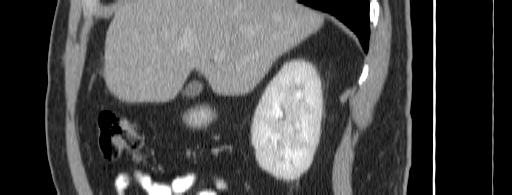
Contrast-enhanced CT, sagittal reformat, soft-tissue window (W 400, L 40).
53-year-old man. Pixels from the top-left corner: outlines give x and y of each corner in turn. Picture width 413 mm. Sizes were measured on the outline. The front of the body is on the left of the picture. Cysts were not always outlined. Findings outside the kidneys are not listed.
The right kidney is seen (101 × 57 mm, mean 155 HU); <outline>290 59 304 59 314 65 321 78 324 115 320 138 309 168 299 178 287 182 274 178 259 166 251 144 250 131 254 111 267 84 284 62</outline>.